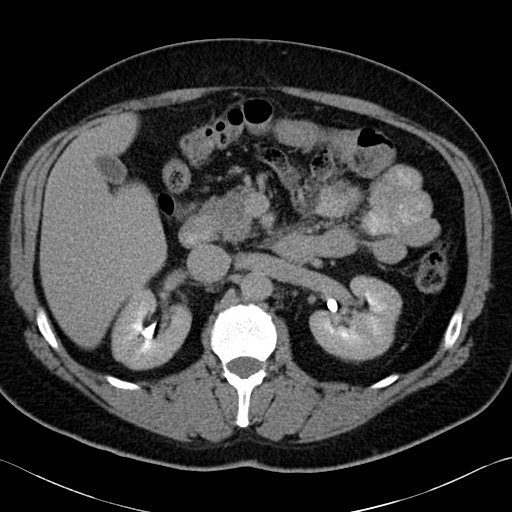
Picture 1: Contrast-enhanced CT (delayed phase), axial slice, soft-tissue window (W 350, L 50).
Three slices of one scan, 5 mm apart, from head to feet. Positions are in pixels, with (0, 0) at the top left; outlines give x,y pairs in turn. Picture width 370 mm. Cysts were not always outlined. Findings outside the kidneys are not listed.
| Finding | Details | Position |
|---|---|---|
| Right kidney | 66 × 53 mm | outline (148,287,159,301,158,292,164,288,169,292,171,303,186,301,191,314,189,331,180,348,167,361,149,368,131,368,116,360,112,354,113,324,120,308,137,288) |
| Left kidney | 70 × 60 mm | outline (364,275,375,277,393,286,402,300,391,344,382,354,364,360,347,360,327,352,315,340,310,330,310,314,314,311,326,308,326,300,332,297,340,286,344,286,349,290,350,282,354,276) |
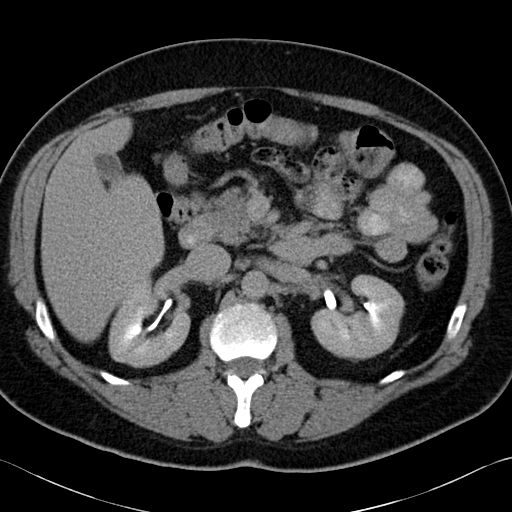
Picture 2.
| Finding | Details | Position |
|---|---|---|
| Right kidney | 68 × 56 mm, averaging 100 HU | outline (151,277,154,282,161,281,172,300,171,309,177,304,175,297,185,299,188,305,190,326,183,344,167,359,157,364,136,367,112,359,108,345,109,331,122,300,136,283) |
| Left kidney | 71 × 59 mm, averaging 100 HU | outline (361,274,382,279,401,294,404,301,399,330,392,345,374,356,361,359,339,357,323,348,315,337,310,325,314,311,325,307,325,299,340,290,346,292,353,300,356,309,363,309,358,297,351,290,352,280) |
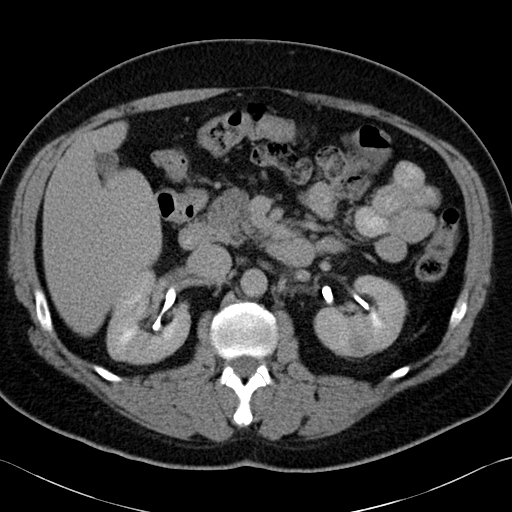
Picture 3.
| Finding | Details | Position |
|---|---|---|
| Right kidney | 71 × 58 mm, averaging 100 HU | outline (152,269,157,277,163,278,168,290,175,294,174,304,182,301,188,304,188,334,180,348,157,362,136,364,115,360,110,356,106,342,112,308,116,299,130,290,139,272) |
| Mass in the middle part of the left kidney | 18 × 14 mm, about 50 HU | outline (354,332,358,332,363,334,367,339,367,346,364,354,357,356,353,355,350,353,348,347,348,337,350,333) |
| Left kidney | 70 × 56 mm, mean 90 HU | outline (373,275,399,287,406,302,406,312,398,335,386,348,360,357,342,356,325,347,315,333,313,320,315,314,324,306,325,299,332,295,334,303,338,306,352,300,348,288,357,277) |
Pathology of the mass in the middle part of the left kidney: papillary renal cell carcinoma.